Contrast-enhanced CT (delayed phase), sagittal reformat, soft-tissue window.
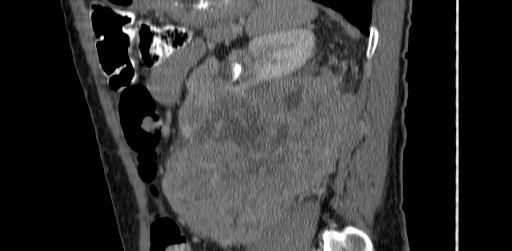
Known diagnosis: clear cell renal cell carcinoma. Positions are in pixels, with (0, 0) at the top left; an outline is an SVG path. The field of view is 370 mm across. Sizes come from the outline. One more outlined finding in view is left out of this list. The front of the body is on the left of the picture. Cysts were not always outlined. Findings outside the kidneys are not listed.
- Left kidney: outline M295 28H305L313 33L312 53L302 67L292 73L260 79L243 86H233L223 73H208L194 80L187 89L190 75L200 64L211 57L222 61L232 48L245 46L250 38Z